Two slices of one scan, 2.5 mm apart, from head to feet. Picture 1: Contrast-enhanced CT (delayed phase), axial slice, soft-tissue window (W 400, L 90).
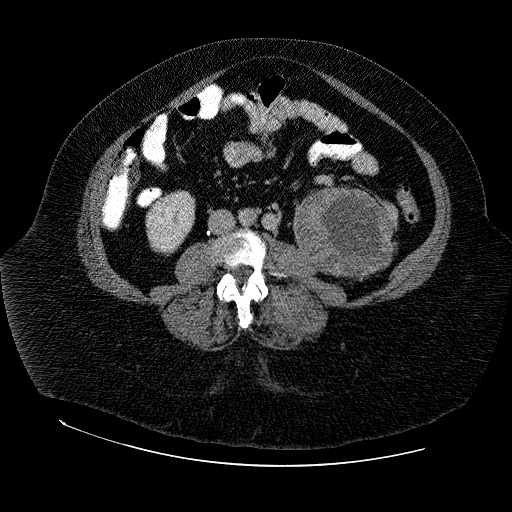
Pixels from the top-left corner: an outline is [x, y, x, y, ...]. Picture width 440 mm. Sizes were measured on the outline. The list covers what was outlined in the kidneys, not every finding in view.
The right kidney is seen (6.0 × 4.0 cm, about 150 HU); outline [178, 190, 187, 191, 195, 200, 194, 222, 177, 250, 168, 255, 152, 250, 145, 221, 148, 209, 163, 196]. The picture shows a left renal mass, 9.4 cm in long axis, averaging 55 HU; outline [346, 187, 366, 191, 377, 202, 388, 205, 396, 217, 391, 240, 396, 248, 391, 262, 384, 269, 360, 279, 337, 277, 318, 270, 306, 261, 295, 240, 293, 221, 297, 205, 313, 190].
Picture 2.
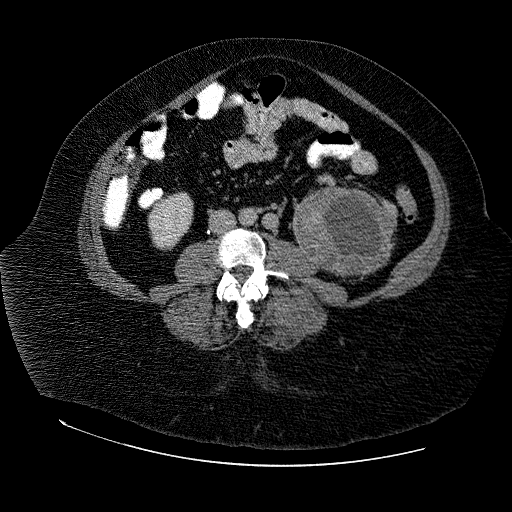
Right kidney: 5.4 cm in long axis, averaging 150 HU; outline [186, 193, 193, 204, 192, 218, 188, 229, 173, 248, 165, 250, 157, 248, 150, 236, 148, 215, 156, 203, 168, 196]. The picture shows a left renal mass, 9.4 × 7.7 cm, averaging 55 HU; outline [331, 186, 359, 189, 392, 210, 396, 223, 392, 237, 393, 247, 387, 263, 365, 275, 342, 276, 307, 261, 296, 240, 292, 222, 294, 206, 310, 190].
Tissue diagnosis of the left renal mass: renal cell carcinoma of the clear cell type.